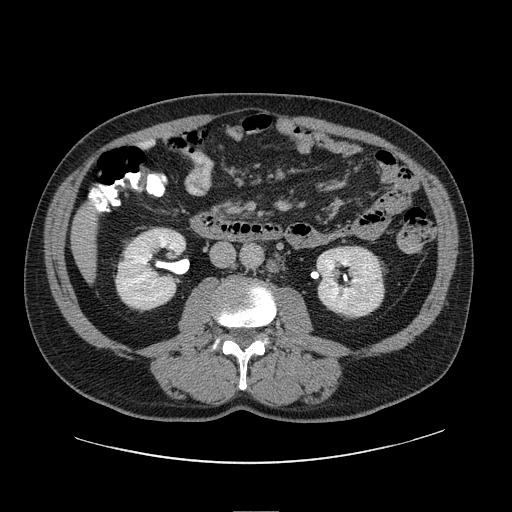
Picture 1: Delayed-phase CT, axial slice, soft-tissue window (W 400, L 50).
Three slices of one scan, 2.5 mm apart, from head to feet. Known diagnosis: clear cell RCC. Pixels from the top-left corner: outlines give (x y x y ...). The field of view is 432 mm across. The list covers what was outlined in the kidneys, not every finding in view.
Right kidney: 76 × 56 mm, about 160 HU; outline (149 228 171 228 184 236 185 250 179 258 184 259 174 294 163 305 141 311 127 306 118 295 115 282 117 264 124 260 122 252 125 245). The picture shows the left kidney, 68 × 62 mm, averaging 140 HU; outline (341 245 357 245 378 256 385 290 379 307 368 315 354 318 338 315 327 309 317 295 316 260 321 252).
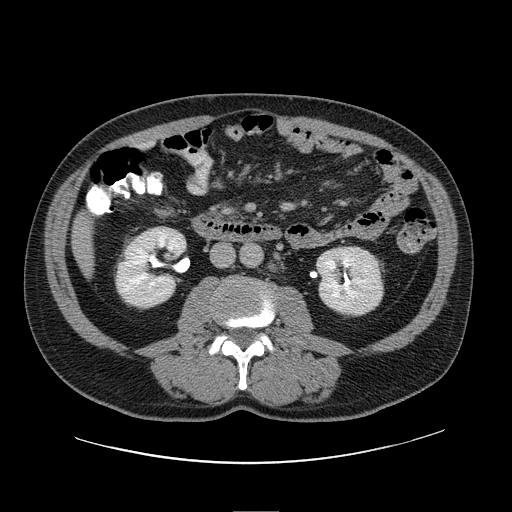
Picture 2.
The picture shows the right kidney, 76 × 55 mm, about 150 HU; outline (163 226 176 229 184 236 186 242 186 251 177 259 171 261 173 264 184 256 180 271 176 272 163 267 150 269 156 272 169 272 177 277 175 288 171 296 155 306 146 308 136 307 126 304 116 291 115 282 117 262 123 262 125 259 122 252 125 244 133 236 148 228). The left kidney is seen (66 × 59 mm, about 150 HU); outline (340 245 354 245 375 255 379 262 383 295 379 305 363 315 343 315 324 304 318 292 321 277 316 275 316 260 321 253).
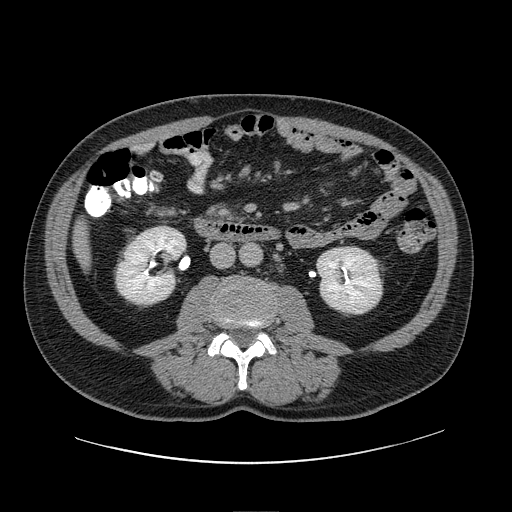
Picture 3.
Right kidney: 75 × 54 mm, about 155 HU; outline (163 225 175 228 184 236 186 250 180 268 174 270 176 281 173 290 166 299 145 307 127 301 116 291 116 265 123 260 124 246 147 228). The picture shows the left kidney, 65 × 57 mm, averaging 155 HU; outline (353 245 370 252 377 260 382 294 376 307 363 314 345 315 329 307 320 295 318 288 321 278 316 274 316 260 332 247).